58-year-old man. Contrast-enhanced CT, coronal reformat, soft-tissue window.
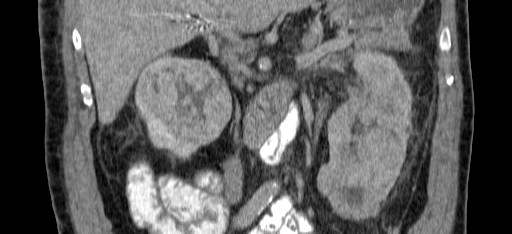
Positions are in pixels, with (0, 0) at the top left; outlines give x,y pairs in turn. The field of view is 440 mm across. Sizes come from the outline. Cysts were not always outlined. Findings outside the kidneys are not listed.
FINDINGS:
1. The picture shows the right kidney, outline (162,56,173,56,174,60,161,67,149,67,141,75,137,95,145,107,166,125,176,142,199,147,187,160,177,159,173,161,163,150,154,147,148,139,145,122,136,111,134,94,142,70).
2. The picture shows a mass in the right kidney, 86 × 68 mm; outline (175,58,190,58,209,61,226,82,231,99,229,119,218,137,209,144,200,146,181,144,168,132,166,125,145,107,138,95,140,77,149,68,167,65).
3. The picture shows the left kidney (part 1 of 2), outline (350,98,350,104,359,121,346,145,330,156,327,120,336,107).
4. The picture shows the left kidney (part 2 of 2), outline (361,51,376,51,393,56,408,82,412,97,386,81,360,79,353,65,354,54).
5. The picture shows a left renal cyst or adjoining cysts, 124 × 66 mm; outline (376,79,398,87,411,98,414,113,411,120,413,131,407,140,406,156,400,172,385,200,381,201,378,214,360,221,352,221,333,212,327,198,319,191,317,176,322,164,329,161,334,152,346,145,354,127,360,121,350,104,349,88,361,80).